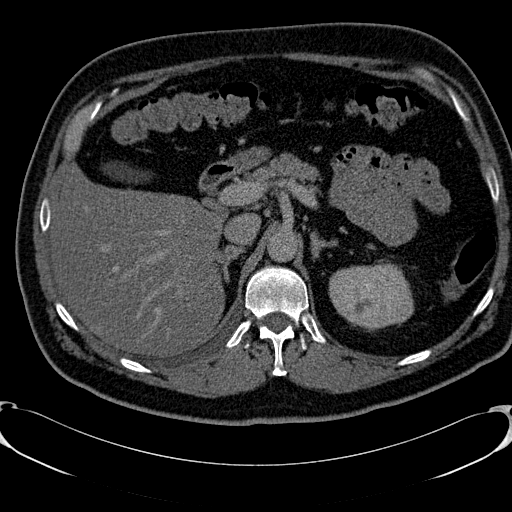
Picture 1: Axial slice of a venous-phase CT, soft-tissue window (W 450, L 110).
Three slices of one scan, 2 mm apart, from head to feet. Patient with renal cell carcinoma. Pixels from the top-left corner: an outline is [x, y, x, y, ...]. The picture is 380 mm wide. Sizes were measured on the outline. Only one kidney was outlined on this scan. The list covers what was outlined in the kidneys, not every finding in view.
- Left kidney: 67 × 52 mm, mean 115 HU; outline [391, 263, 401, 268, 409, 284, 413, 310, 409, 318, 398, 324, 370, 330, 351, 323, 338, 313, 328, 292, 329, 279, 332, 273, 352, 266]
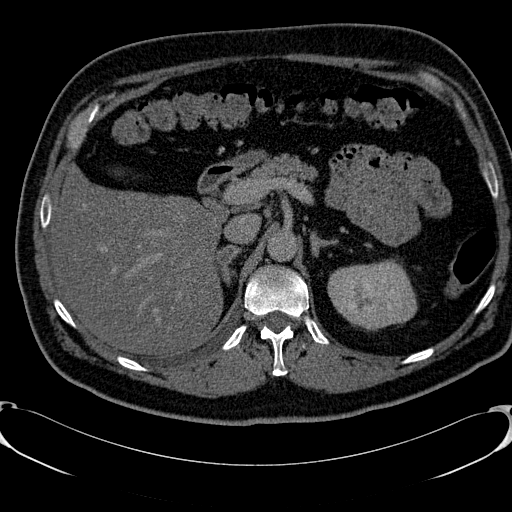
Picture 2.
- Left kidney: 70 × 55 mm, averaging 110 HU; outline [394, 260, 402, 264, 409, 278, 417, 304, 415, 314, 402, 323, 392, 323, 375, 330, 352, 324, 334, 308, 327, 293, 327, 282, 330, 274, 339, 268]
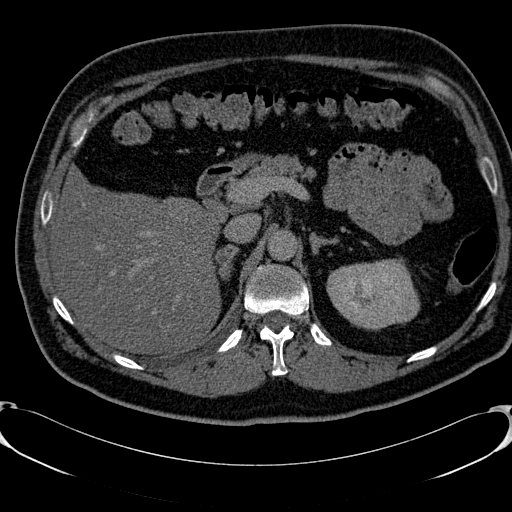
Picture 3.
- Left kidney: 72 mm in long axis, mean 115 HU; outline [386, 259, 401, 259, 410, 275, 419, 302, 419, 308, 412, 318, 403, 323, 393, 323, 373, 330, 352, 324, 334, 308, 326, 290, 326, 282, 332, 271, 354, 264]